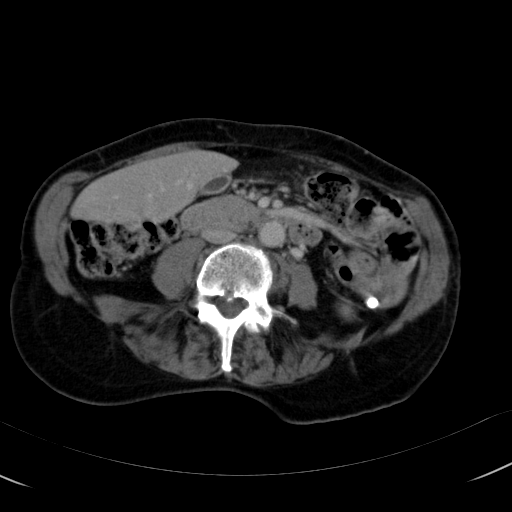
Contrast-enhanced CT (venous phase), axial slice, soft-tissue window.
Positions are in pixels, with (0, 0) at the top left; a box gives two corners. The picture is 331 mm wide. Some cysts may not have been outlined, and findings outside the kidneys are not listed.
The left kidney is seen (13 × 10 mm); box x1=338 y1=300 x2=354 y2=318.